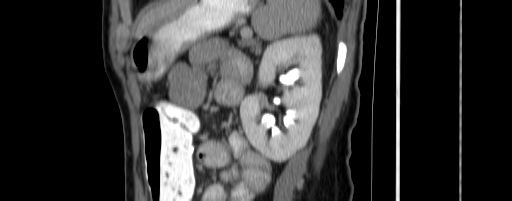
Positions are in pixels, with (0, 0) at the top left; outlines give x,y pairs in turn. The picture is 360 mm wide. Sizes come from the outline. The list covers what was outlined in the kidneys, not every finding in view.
FINDINGS: The picture shows the left kidney, 94 mm in long axis; outline (315,34,321,46,321,96,317,117,305,145,284,161,276,162,260,153,248,140,241,122,241,103,257,87,258,68,268,45,282,38).
Sagittal reformat of a contrast-enhanced CT, soft-tissue window (W 450, L 110).